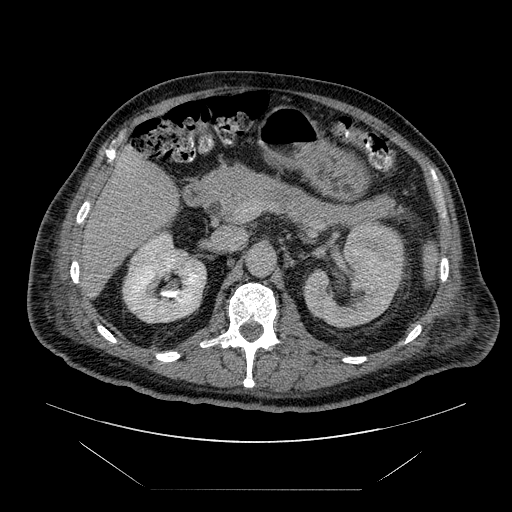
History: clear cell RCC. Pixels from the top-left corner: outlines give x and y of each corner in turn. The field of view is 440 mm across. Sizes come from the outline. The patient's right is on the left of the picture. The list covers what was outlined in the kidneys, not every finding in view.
- Right kidney: 8.2 cm in long axis; <outline>166 230 172 236 175 247 195 255 204 264 206 283 202 301 197 310 173 321 147 323 128 311 122 299 121 287 127 274 127 265 134 252 148 239</outline>
- Left kidney: 10.3 cm in long axis, about 90 HU; <outline>361 223 379 223 391 227 401 236 405 259 400 284 387 309 364 324 342 328 312 316 303 294 306 277 316 269 325 271 340 305 345 305 350 298 349 281 347 278 345 288 338 289 338 278 333 272 335 258 343 249 350 230</outline>
Axial slice of a contrast-enhanced CT, soft-tissue window (W 360, L 60).